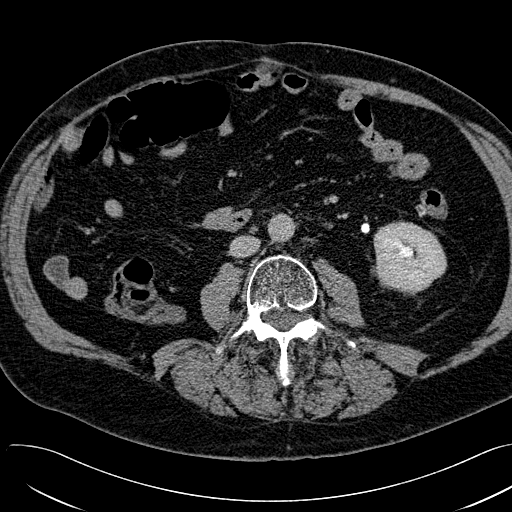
TECHNIQUE: Contrast-enhanced CT (delayed phase), axial slice, soft-tissue window.
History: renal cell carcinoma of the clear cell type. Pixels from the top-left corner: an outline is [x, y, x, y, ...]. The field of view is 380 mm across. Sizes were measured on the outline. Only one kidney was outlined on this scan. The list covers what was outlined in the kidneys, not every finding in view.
FINDINGS: Left kidney: 6.0 × 5.3 cm; outline [391, 222, 411, 222, 432, 232, 446, 257, 447, 265, 444, 274, 427, 288, 413, 294, 382, 286, 373, 272, 376, 262, 374, 235, 379, 227].